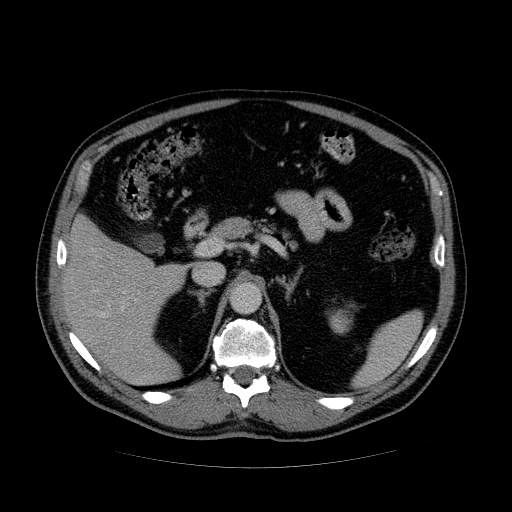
Contrast-enhanced CT (venous phase), axial slice, soft-tissue window (W 400, L 90).
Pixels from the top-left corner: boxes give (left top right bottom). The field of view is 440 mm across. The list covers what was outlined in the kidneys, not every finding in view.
Left kidney: 3.0 × 2.6 cm; box (326 304 354 334).